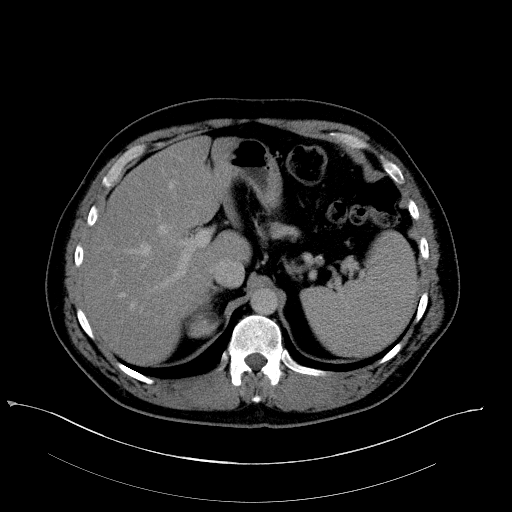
Contrast-enhanced CT, axial slice, soft-tissue window (W 300, L 70).
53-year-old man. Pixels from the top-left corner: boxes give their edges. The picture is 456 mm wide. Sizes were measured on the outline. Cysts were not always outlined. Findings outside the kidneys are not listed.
[{"finding": "right renal mass", "details": "36 × 28 mm", "box": "(left=185, top=302, right=221, bottom=338)"}]
The right renal mass proved to be renal cell carcinoma of the clear cell type.